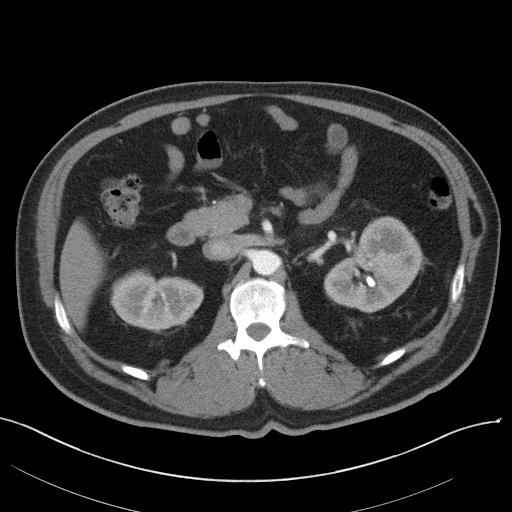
Picture 1: Axial slice of a contrast-enhanced CT, soft-tissue window.
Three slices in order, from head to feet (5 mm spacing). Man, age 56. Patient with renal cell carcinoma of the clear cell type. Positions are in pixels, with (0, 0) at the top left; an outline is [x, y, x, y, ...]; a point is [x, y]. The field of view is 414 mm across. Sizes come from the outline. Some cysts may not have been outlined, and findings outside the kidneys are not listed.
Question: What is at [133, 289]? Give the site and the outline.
Answer: Right kidney, 76 × 50 mm; outline [144, 269, 157, 279, 176, 276, 190, 280, 202, 289, 203, 297, 185, 324, 153, 331, 128, 324, 116, 313, 110, 301, 113, 284, 132, 271].
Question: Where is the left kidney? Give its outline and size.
Answer: Outline [385, 216, 403, 222, 415, 238, 422, 254, 420, 268, 403, 294, 385, 307, 369, 313, 330, 300, 324, 287, 324, 279, 335, 264, 349, 256, 346, 248, 353, 240, 358, 243, 367, 224], 86 × 59 mm.
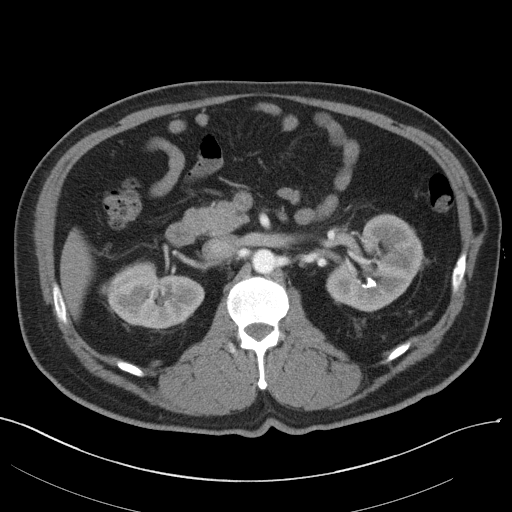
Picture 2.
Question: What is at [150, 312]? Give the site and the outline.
Answer: Right kidney, 79 mm in long axis; outline [146, 261, 154, 263, 159, 277, 173, 272, 197, 281, 203, 288, 204, 296, 194, 313, 182, 323, 159, 329, 133, 325, 109, 307, 107, 295, 112, 286, 109, 280, 124, 267].
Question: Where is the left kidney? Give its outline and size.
Answer: Outline [386, 213, 409, 224, 420, 241, 423, 257, 403, 294, 369, 312, 337, 302, 327, 291, 327, 277, 337, 266, 340, 257, 346, 255, 346, 246, 352, 237, 361, 233, 366, 221], 87 × 62 mm.
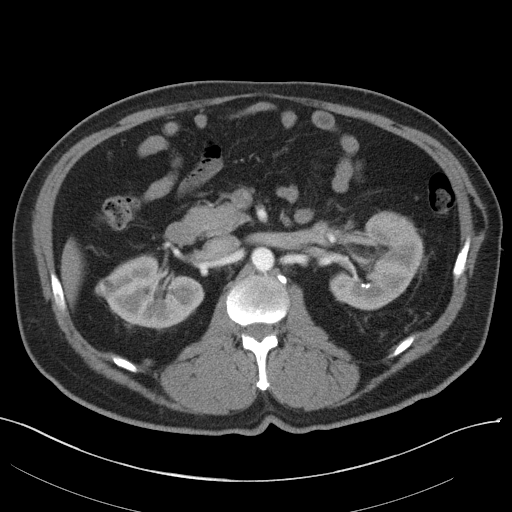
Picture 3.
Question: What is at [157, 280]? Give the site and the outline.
Answer: Right kidney, 82 mm in long axis; outline [149, 254, 156, 257, 159, 265, 167, 265, 169, 272, 196, 280, 203, 290, 203, 298, 193, 313, 177, 324, 162, 328, 140, 326, 127, 322, 110, 310, 104, 298, 115, 291, 116, 286, 104, 277, 121, 263].
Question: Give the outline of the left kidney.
Answer: Outline [378, 212, 395, 212, 412, 221, 422, 242, 421, 261, 408, 286, 398, 297, 371, 310, 360, 309, 336, 300, 330, 290, 329, 283, 333, 276, 344, 270, 339, 262, 341, 254, 347, 254, 345, 246, 352, 234, 363, 231, 366, 222], 88 × 61 mm.